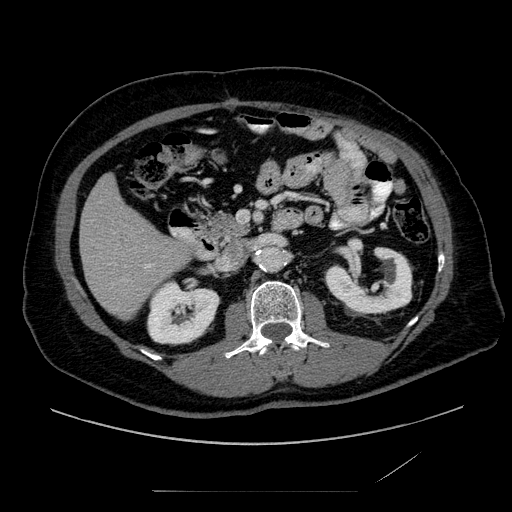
Picture 1: Contrast-enhanced CT, axial slice, soft-tissue window (W 400, L 90).
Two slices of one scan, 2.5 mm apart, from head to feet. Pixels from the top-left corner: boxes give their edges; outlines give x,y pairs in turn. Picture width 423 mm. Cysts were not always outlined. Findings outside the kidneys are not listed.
The picture shows the right kidney, 6.7 × 5.4 cm; outline (175,281,182,289,187,286,207,288,215,291,219,297,219,304,210,324,201,336,190,342,160,343,153,341,148,333,149,302,155,291,165,282). The left kidney is seen; outline (377,247,383,247,404,255,410,267,412,281,411,299,404,306,385,312,363,313,350,309,330,293,327,286,325,274,330,267,339,265,350,272,354,261,358,260,360,264,360,284,369,289,375,281,383,279,391,285,396,279,397,266,393,258,379,260,373,254,373,250). The picture shows a cyst in the left kidney, 2.2 × 1.4 cm; outline (392,258,396,266,395,279,393,283,390,284,384,280,384,273,380,270,380,266,381,261).
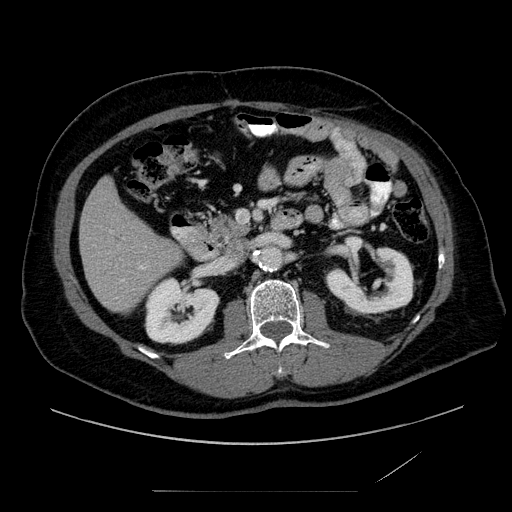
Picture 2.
Right kidney: 6.8 × 5.5 cm; outline (171,277,179,282,209,288,216,291,219,298,211,323,200,336,181,343,153,340,148,336,144,325,145,303,148,294,158,283). Left kidney: outline (387,247,403,253,411,266,413,278,412,297,404,306,376,313,362,313,350,309,330,292,327,285,326,277,329,271,339,268,351,277,354,266,358,263,360,284,370,294,373,281,384,278,389,282,394,278,391,274,385,273,373,259,375,249). The picture shows a cyst in the left kidney (part 1 of 2), 1.1 cm in long axis; box (left=382, top=261, right=394, bottom=269). The picture shows a cyst in the left kidney (part 2 of 2), 0.8 × 0.7 cm; box (left=385, top=273, right=393, bottom=281).